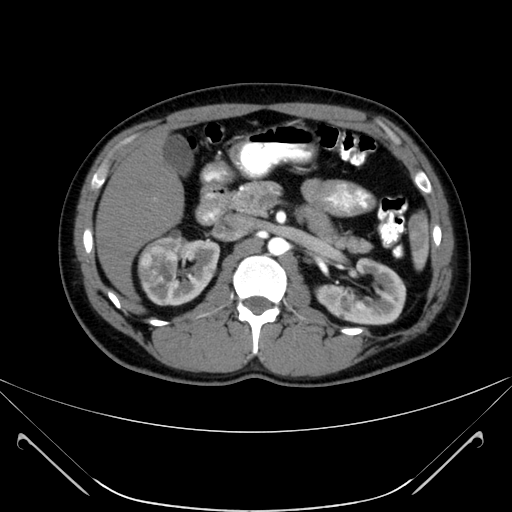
Picture 1: Axial slice of an arterial-phase CT, soft-tissue window (W 350, L 50), mean of 3 thin slices.
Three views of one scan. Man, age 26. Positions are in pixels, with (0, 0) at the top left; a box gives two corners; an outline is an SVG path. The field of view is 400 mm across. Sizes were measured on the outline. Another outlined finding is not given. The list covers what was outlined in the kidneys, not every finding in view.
The picture shows a mass in the upper pole of the right kidney, 3.5 cm in long axis, about 75 HU; outline M151 244H160L175 252L178 258L177 273L175 278L168 283L150 284L141 280L138 275L139 255L146 246Z. A right renal cyst (no. 1) is seen (1.0 cm in long axis, averaging 5 HU); box x1=169 y1=229 x2=180 y2=239. Right kidney: outline M168 235L175 240L181 236L187 241L199 239L216 242L219 247L216 270L200 295L177 305H160L148 299L140 279L150 285L168 284L181 267L175 252L160 243L148 244Z. Left kidney: outline M368 258L396 272L404 285L405 298L396 320L390 323H354L344 320L343 314L337 317L317 299L315 291L322 285L338 281L351 288L359 298L367 296L377 298L372 275L350 274L358 259Z.
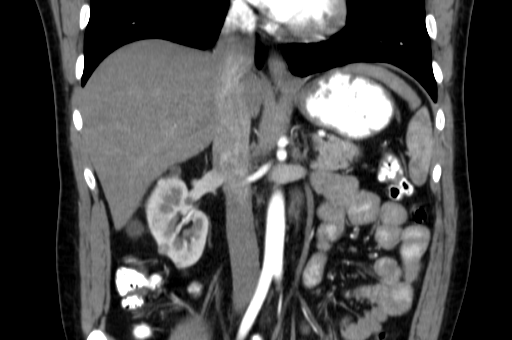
Picture 2: Arterial-phase CT, coronal reformat, soft-tissue window (W 350, L 50).
Outer part of the right renal cyst (no. 2): 1.4 × 1.3 cm; outline M129 220H135L140 222L143 227L141 234L133 237L128 234L126 227Z. A right renal cyst (no. 1) is seen (1.0 × 0.8 cm, about 5 HU); box x1=170 y1=165 x2=180 y2=175. Right kidney: 7.6 × 4.8 cm; outline M168 174L180 175L187 188H194L199 210L204 211L208 221L201 256L194 264L183 269L177 267L165 255L170 250L168 245L162 243L157 246L147 227L145 203L157 180Z.
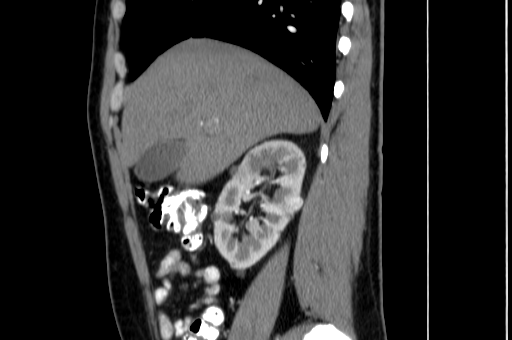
Picture 3: Arterial-phase CT, sagittal reformat, soft-tissue window (W 350, L 50).
A right renal cyst (no. 1) is seen (0.9 cm in long axis); box x1=229 y1=165 x2=238 y2=174. The right kidney is seen (10.9 × 5.8 cm); outline M271 139L293 142L305 158L301 198L290 195L285 202L287 209L296 211L293 214L286 212L285 216L291 220L274 247L255 264L244 269L231 267L214 241L212 220L218 217L212 213L217 199L231 175L238 172V165L254 146Z. Edge of the mass in the upper pole of the right kidney: 1.3 cm in long axis; outline M261 158H267L270 162V168L264 173L260 172L258 170V165Z.
In three dimensions the right renal cyst (no. 1) is 1.0 × 0.9 × 0.9 cm (long axis, short axis, height), with a volume near 0.4 mL.
The mass in the upper pole of the right kidney proved to be clear cell RCC.